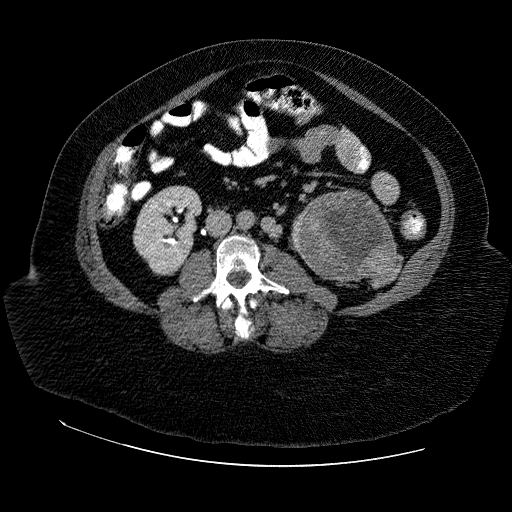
Picture 1: Delayed-phase CT, axial slice, soft-tissue window (W 400, L 90).
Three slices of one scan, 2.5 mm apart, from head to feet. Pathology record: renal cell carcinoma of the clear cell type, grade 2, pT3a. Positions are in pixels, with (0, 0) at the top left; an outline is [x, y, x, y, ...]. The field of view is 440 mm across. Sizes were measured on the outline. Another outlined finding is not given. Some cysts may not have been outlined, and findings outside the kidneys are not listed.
FINDINGS:
1. The right kidney is seen (8.1 × 5.3 cm, mean 150 HU); outline [185, 186, 195, 191, 201, 204, 201, 211, 195, 217, 193, 243, 178, 270, 170, 274, 155, 274, 134, 247, 133, 235, 137, 217, 144, 203, 162, 189].
2. The picture shows a tumor in the left kidney, 10.0 cm in long axis, averaging 65 HU; outline [345, 189, 365, 192, 386, 219, 396, 244, 399, 259, 394, 277, 382, 282, 363, 277, 359, 281, 342, 283, 320, 277, 300, 256, 292, 242, 292, 227, 295, 217, 307, 203, 323, 194].
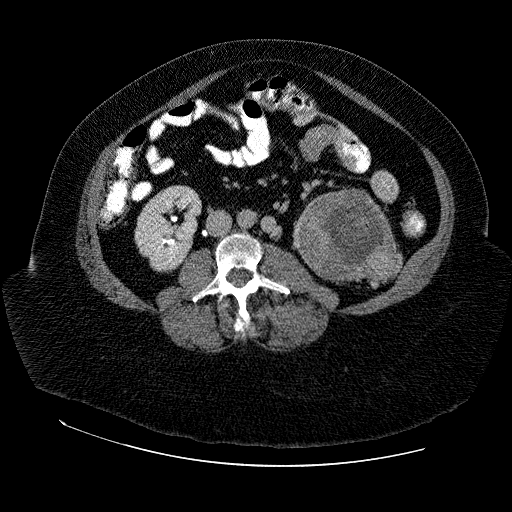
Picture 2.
FINDINGS:
1. The picture shows the right kidney, 7.8 cm in long axis, averaging 150 HU; outline [176, 185, 186, 186, 195, 190, 201, 203, 201, 211, 195, 217, 196, 228, 191, 246, 174, 270, 166, 272, 154, 270, 134, 242, 137, 218, 145, 203, 163, 189].
2. The picture shows a tumor in the left kidney, 9.8 × 8.1 cm, about 60 HU; outline [341, 189, 365, 190, 387, 217, 394, 236, 399, 264, 394, 277, 383, 282, 369, 281, 365, 277, 358, 281, 341, 282, 324, 279, 315, 274, 293, 243, 294, 223, 307, 203, 317, 196].
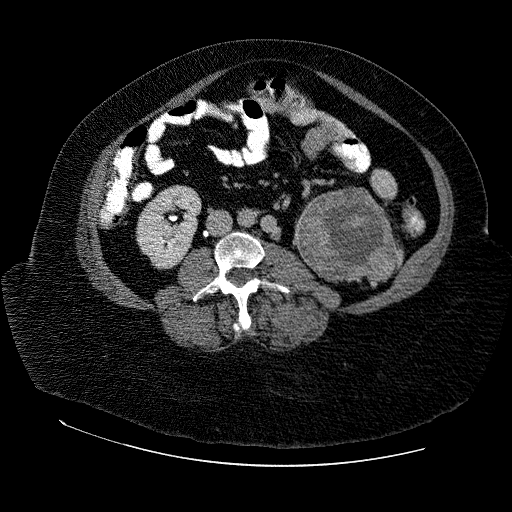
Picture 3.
FINDINGS:
1. The picture shows the right kidney, 7.5 × 5.0 cm, mean 150 HU; outline [177, 185, 193, 189, 200, 199, 201, 207, 188, 250, 172, 267, 157, 268, 142, 253, 136, 240, 139, 216, 146, 204, 165, 189].
2. Tumor in the left kidney: 9.6 cm in long axis, about 60 HU; outline [348, 187, 366, 189, 387, 214, 398, 244, 399, 261, 394, 273, 384, 281, 369, 281, 365, 276, 358, 281, 344, 280, 335, 282, 319, 277, 301, 257, 293, 241, 299, 216, 312, 198].